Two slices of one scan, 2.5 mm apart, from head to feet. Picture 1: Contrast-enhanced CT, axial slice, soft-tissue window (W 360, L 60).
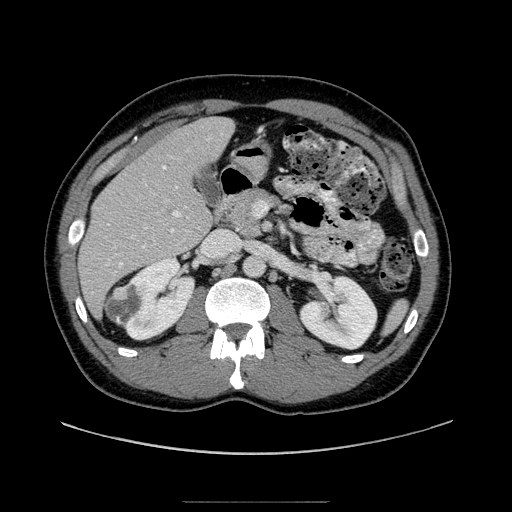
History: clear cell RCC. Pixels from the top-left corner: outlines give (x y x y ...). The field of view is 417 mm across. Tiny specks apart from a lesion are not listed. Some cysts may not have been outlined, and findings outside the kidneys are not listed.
- Region outlined for the mass in the right kidney: outline (133 284 140 291 142 304 137 314 126 325 120 325 107 316 105 304 114 287)
- Right kidney: 7.4 cm in long axis; outline (164 259 175 259 184 273 192 276 194 280 191 296 178 320 168 329 151 338 135 340 123 326 140 310 143 299 137 286 132 283 125 285 147 266)
- Left kidney: 6.4 × 5.8 cm; outline (336 276 350 278 361 286 377 312 373 331 364 343 353 349 321 340 309 331 300 318 300 308)
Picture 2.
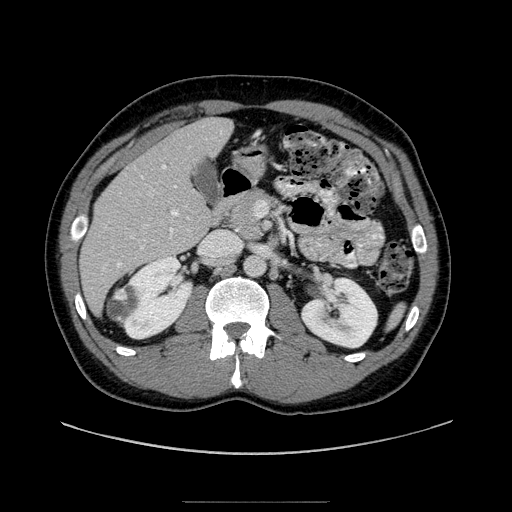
- Region outlined for the mass in the right kidney: outline (130 285 136 289 138 305 121 324 116 320 111 320 107 313 107 303 115 288)
- Right kidney: 7.5 cm in long axis; outline (174 257 180 262 185 279 192 284 184 307 166 329 142 339 130 337 122 325 137 308 139 299 136 288 125 285 147 264)
- Left kidney: 6.3 × 5.6 cm; outline (337 277 348 278 361 286 373 301 378 315 377 323 366 342 353 348 323 340 309 331 301 317 303 306 322 286 330 284)